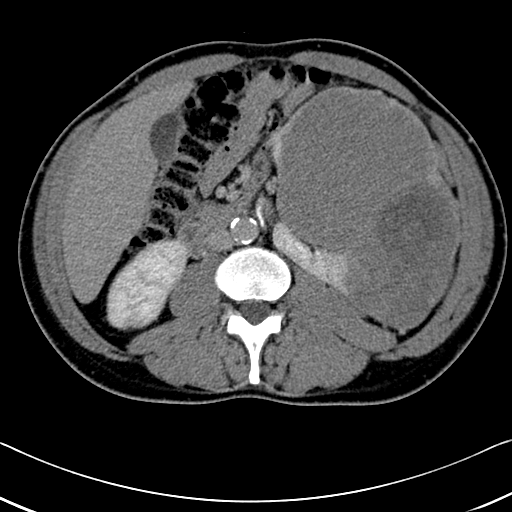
Picture 1: Axial slice of a delayed-phase CT, soft-tissue window (W 300, L 70).
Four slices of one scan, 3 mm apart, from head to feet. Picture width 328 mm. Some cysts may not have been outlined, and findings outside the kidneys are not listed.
Right kidney: 71 mm in long axis. The picture shows the left kidney. The picture shows a tumor in the left kidney, 164 × 112 mm.
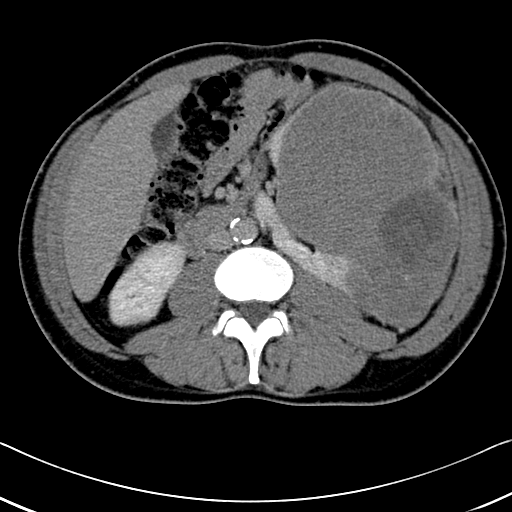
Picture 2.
The picture shows the right kidney, 67 × 34 mm. The left kidney is seen. The picture shows a tumor in the left kidney, 165 × 112 mm.
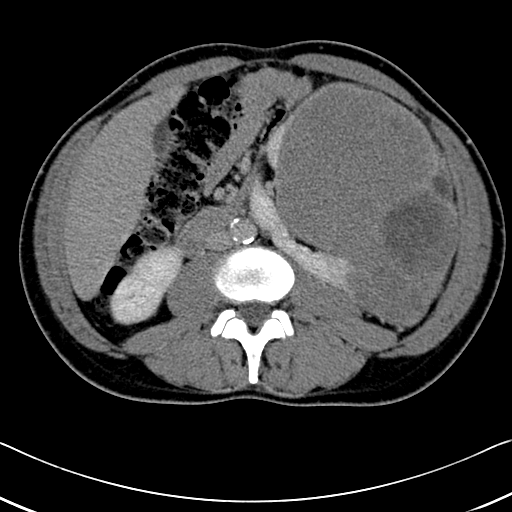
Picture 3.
Right kidney: 62 × 32 mm. The left kidney (part 1 of 2) is seen (14 × 4 mm). Left kidney (part 2 of 2). Tumor in the left kidney: 165 × 111 mm.
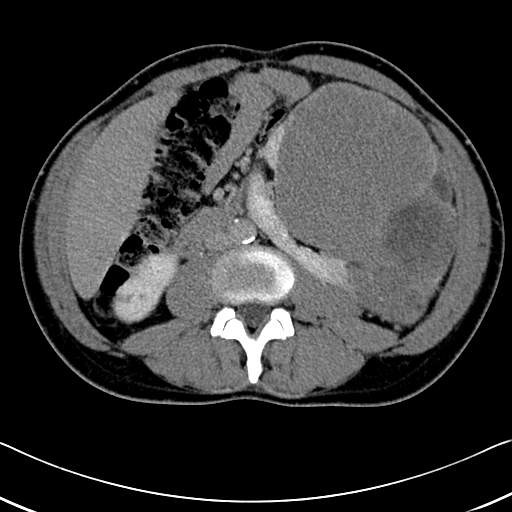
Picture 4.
The picture shows the right kidney. The left kidney (part 1 of 2) is seen (18 × 8 mm). The picture shows the left kidney (part 2 of 2). Tumor in the left kidney: 164 × 111 mm.
The tumor in the left kidney proved to be papillary renal cell carcinoma.